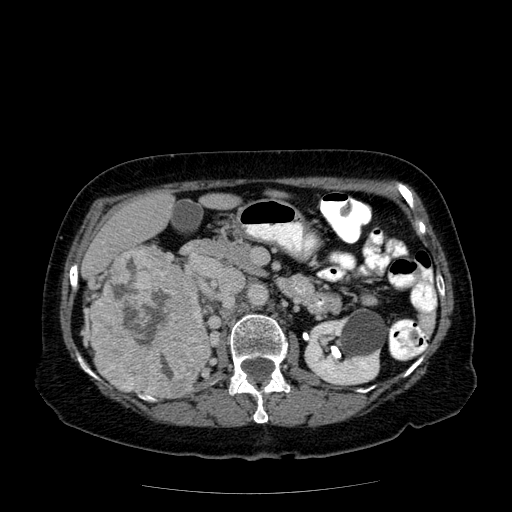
Axial slice of a contrast-enhanced CT (delayed phase), soft-tissue window (W 400, L 90).
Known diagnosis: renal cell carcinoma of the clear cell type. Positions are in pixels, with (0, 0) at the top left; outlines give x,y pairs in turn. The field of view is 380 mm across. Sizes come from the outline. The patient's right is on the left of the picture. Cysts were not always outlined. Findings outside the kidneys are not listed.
[{"finding": "mass in the right kidney", "details": "117 × 88 mm, about 120 HU", "outline": "(156,245,171,254,176,262,197,282,211,352,200,371,192,392,184,397,161,400,141,391,118,390,97,371,94,363,90,305,99,295,115,258,139,246)"}, {"finding": "left kidney", "details": "about 190 HU", "outline": "(347,317,339,335,342,358,365,357,379,350,379,368,377,375,366,382,343,385,328,382,316,375,306,363,304,354,312,327,325,321)"}, {"finding": "cyst in the left kidney", "details": "39 mm in long axis, about 20 HU", "outline": "(359,309,367,309,378,314,386,328,385,339,381,347,365,356,345,355,340,345,340,336,348,317)"}]